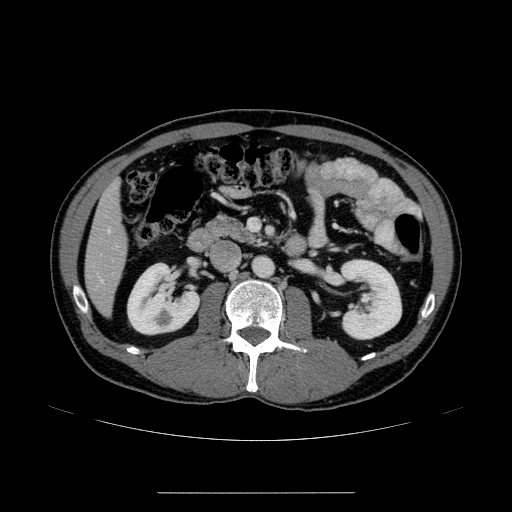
Contrast-enhanced CT, axial slice, soft-tissue window (W 400, L 90).
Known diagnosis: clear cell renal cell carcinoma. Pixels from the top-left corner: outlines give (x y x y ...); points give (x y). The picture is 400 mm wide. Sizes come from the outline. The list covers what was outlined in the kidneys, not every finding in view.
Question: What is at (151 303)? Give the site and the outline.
Answer: Right kidney, 59 × 55 mm; outline (161 262 179 275 177 280 179 284 173 296 180 296 184 284 187 283 198 293 199 305 192 317 180 328 152 335 144 334 135 331 129 322 127 302 138 276 150 266).
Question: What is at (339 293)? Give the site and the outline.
Answer: Left kidney (part 1 of 2), 12 mm in long axis; outline (350 291 352 292 347 295 340 295 338 293 339 292 346 293).
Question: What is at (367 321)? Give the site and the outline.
Answer: Left kidney (part 2 of 2), 65 mm in long axis; outline (351 259 367 259 382 265 393 276 398 287 402 306 399 321 394 327 372 339 354 339 341 326 340 312 346 312 349 303 356 302 360 292 356 290 359 282 338 285 341 266).